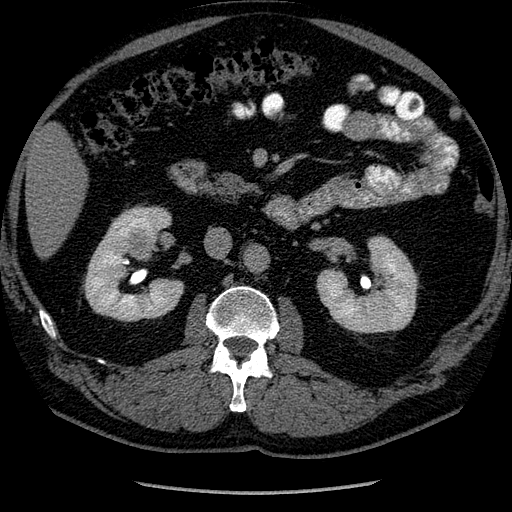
Picture 1: Delayed-phase CT, axial slice, soft-tissue window (W 450, L 110).
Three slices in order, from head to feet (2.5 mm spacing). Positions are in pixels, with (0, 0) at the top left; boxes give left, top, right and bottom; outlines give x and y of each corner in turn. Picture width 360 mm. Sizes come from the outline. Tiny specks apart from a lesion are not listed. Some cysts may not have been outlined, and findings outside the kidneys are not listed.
The right kidney (part 1 of 2) is seen; <outline>138 205 160 206 171 213 171 224 163 229 170 235 170 245 164 250 161 244 157 242 159 250 156 251 157 239 153 232 142 226 135 226 128 232 126 249 131 257 130 265 133 267 142 266 143 261 151 258 147 267 148 273 142 285 147 286 152 279 158 277 174 277 181 280 183 291 177 305 161 317 128 322 95 313 85 298 82 286 87 264 98 242 105 234 112 220 125 209</outline>. The picture shows the right kidney (part 2 of 2), 5 × 4 mm; <box>172 263 177 269</box>. Right renal mass: 25 mm in long axis; <outline>134 227 145 228 153 232 155 235 156 250 147 260 143 261 135 259 128 253 126 238 128 231</outline>. The left kidney (part 1 of 2) is seen (9 × 7 mm); <box>346 251 356 261</box>. Left kidney (part 2 of 2): 74 mm in long axis; <outline>374 236 384 236 400 248 417 274 418 286 414 314 410 323 396 331 358 333 347 330 332 319 321 302 316 286 318 274 324 269 335 266 334 262 337 260 339 268 347 276 350 287 359 295 364 293 359 286 360 274 363 272 373 275 364 259 369 254 367 241</outline>.
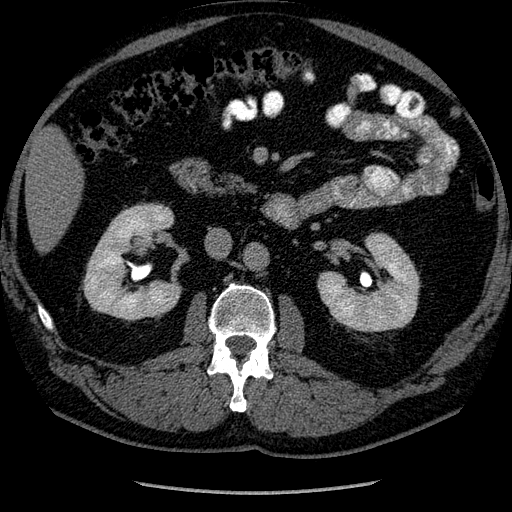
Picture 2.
Right kidney: 90 × 70 mm; <outline>142 203 162 204 170 207 173 213 173 224 165 230 171 236 171 245 157 243 155 249 151 249 149 235 136 235 131 244 133 254 124 256 135 263 148 260 153 263 153 269 141 283 143 285 157 278 169 279 171 268 175 263 182 288 176 304 160 317 132 321 98 313 84 297 82 281 88 258 103 231 119 211</outline>. The picture shows the edge of the right renal mass, 17 mm in long axis; <outline>148 235 150 236 151 240 151 247 148 250 147 255 139 257 133 254 132 250 132 245 134 237 136 236</outline>. The left kidney (part 1 of 3) is seen (4 × 2 mm); <box>335 260 338 265</box>. Left kidney (part 2 of 3): 6 mm in long axis; <box>344 253 351 260</box>. The left kidney (part 3 of 3) is seen (74 × 73 mm); <outline>373 232 381 232 402 247 418 273 420 285 415 314 410 323 399 329 380 332 351 330 332 318 320 298 317 279 321 272 331 270 346 276 350 287 358 286 359 272 362 270 375 278 362 258 365 255 352 251 360 248 368 253 365 244 366 237</outline>.
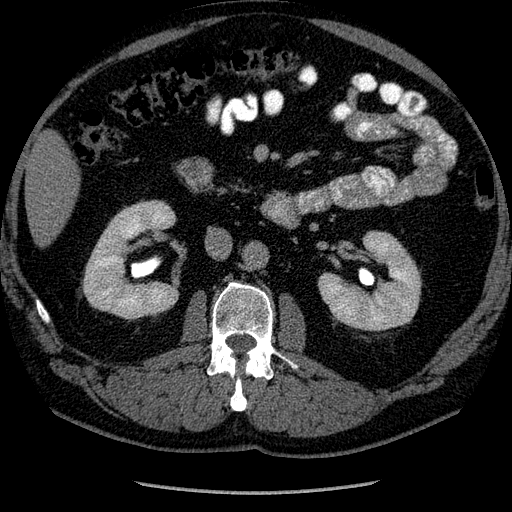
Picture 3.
Right kidney: 90 × 70 mm; <outline>140 200 163 200 175 213 174 225 164 231 170 236 172 244 169 238 133 251 127 256 125 274 130 276 131 261 159 253 163 257 161 265 146 278 170 284 172 269 175 267 178 280 176 302 156 316 132 320 94 308 86 300 81 284 87 259 103 228 119 209</outline>. The picture shows the left kidney (part 1 of 2), 7 × 4 mm; <box>334 261 340 269</box>. The left kidney (part 2 of 2) is seen (74 mm in long axis); <outline>371 230 385 231 396 237 414 259 421 279 420 299 411 322 381 331 355 329 334 319 318 287 318 278 325 272 339 274 350 283 362 286 357 276 357 268 361 266 388 279 386 267 373 259 366 262 344 257 353 252 355 247 364 249 362 239 366 232</outline>.
Pathology of the right renal mass: renal cell carcinoma of the clear cell type.